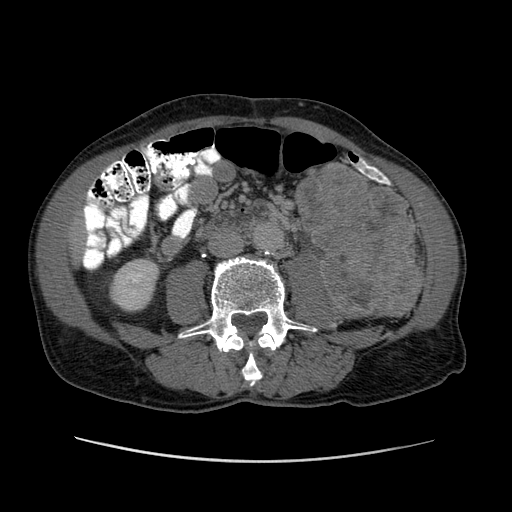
Axial slice of a contrast-enhanced CT (delayed phase), soft-tissue window (W 450, L 110).
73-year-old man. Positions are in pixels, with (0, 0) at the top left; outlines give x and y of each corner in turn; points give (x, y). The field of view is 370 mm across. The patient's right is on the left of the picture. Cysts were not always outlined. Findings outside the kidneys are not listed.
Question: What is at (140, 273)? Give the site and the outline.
Answer: Right kidney, 42 × 34 mm; <outline>144 258 152 260 158 267 159 274 152 300 144 309 138 311 127 311 118 307 112 302 109 295 110 285 114 274 120 267 133 259</outline>.
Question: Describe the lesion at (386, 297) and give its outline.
Answer: Left renal mass, 126 × 80 mm; <outline>337 162 352 168 370 183 393 189 407 200 407 214 415 225 415 245 424 280 415 305 407 316 349 320 338 317 332 312 319 271 320 254 301 230 295 198 298 184 307 174 322 165</outline>.
Pathology of the left renal mass: renal cell carcinoma of the clear cell type.